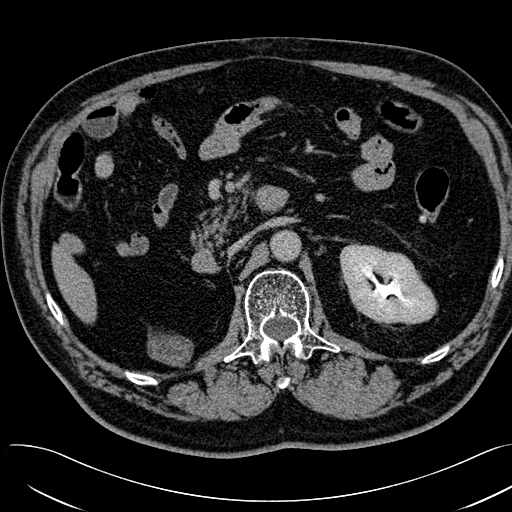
Picture 1: Axial slice of a delayed-phase CT, soft-tissue window.
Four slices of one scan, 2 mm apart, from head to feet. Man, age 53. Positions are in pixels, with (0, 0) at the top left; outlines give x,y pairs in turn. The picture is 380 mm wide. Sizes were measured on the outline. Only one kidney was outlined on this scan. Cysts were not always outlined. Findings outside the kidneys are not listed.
The left kidney is seen (8.4 cm in long axis); outline (358,244,405,255,432,291,437,301,436,313,421,322,383,323,357,311,342,276,340,256,342,250,349,245).
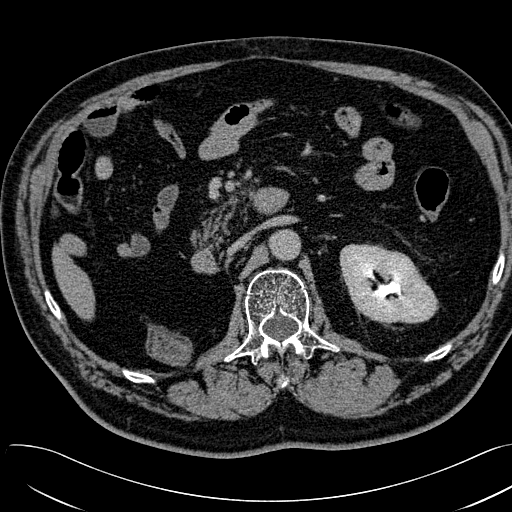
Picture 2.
The picture shows the left kidney, 8.4 × 5.4 cm; outline (353,244,371,245,405,255,433,291,438,302,437,310,428,319,413,323,383,323,359,312,342,277,341,250).
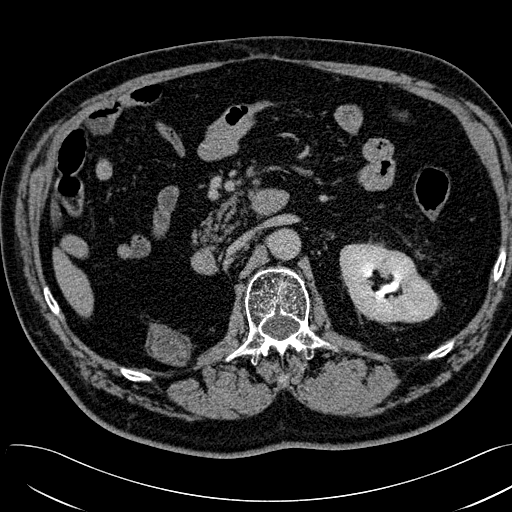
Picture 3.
The picture shows the left kidney, 8.4 cm in long axis; outline (370,243,403,253,437,293,440,301,439,307,433,316,414,322,385,323,368,318,357,310,342,278,340,254,342,249,352,244).
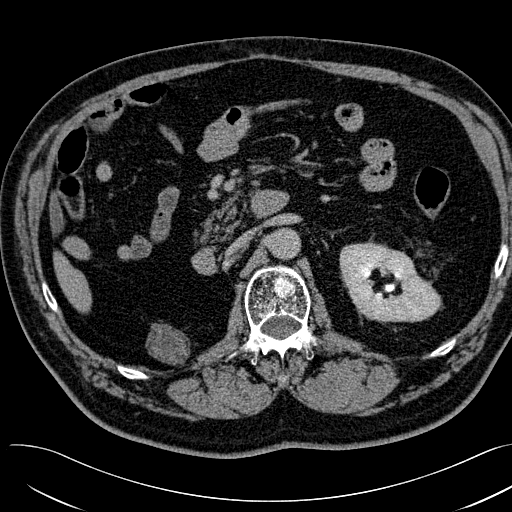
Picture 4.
The left kidney is seen (8.6 × 5.6 cm); outline (370,242,404,253,411,259,417,274,430,282,440,295,441,307,434,314,416,321,380,321,368,318,358,311,344,284,340,266,341,251,346,246).